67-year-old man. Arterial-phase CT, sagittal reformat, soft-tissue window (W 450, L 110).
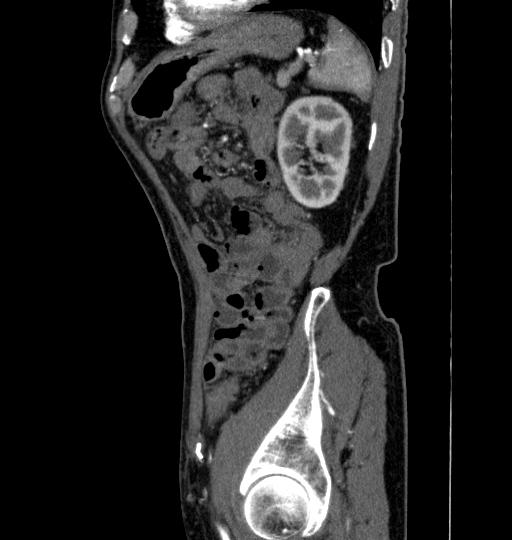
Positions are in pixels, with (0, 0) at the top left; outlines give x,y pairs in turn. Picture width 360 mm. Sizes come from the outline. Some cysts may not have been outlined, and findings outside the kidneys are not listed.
[{"finding": "left kidney", "details": "80 mm in long axis", "outline": "(320,95,331,97,345,108,352,122,347,173,338,196,329,205,310,208,292,197,284,181,277,158,279,121,291,102,303,96)"}]